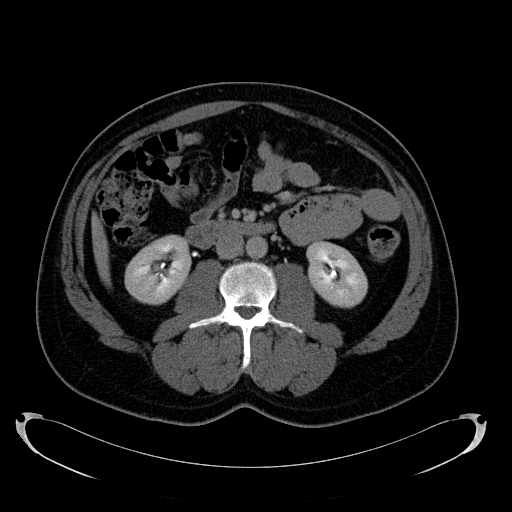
TECHNIQUE: Axial slice of a contrast-enhanced CT, soft-tissue window (W 450, L 110).
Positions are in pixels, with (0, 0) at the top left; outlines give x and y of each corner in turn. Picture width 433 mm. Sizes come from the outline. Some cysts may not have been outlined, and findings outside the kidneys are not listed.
FINDINGS:
1. The picture shows the right kidney, 67 × 48 mm; <outline>164 235 182 236 188 243 192 261 183 286 168 301 158 305 146 304 132 298 124 284 124 272 132 257 141 247</outline>.
2. The left kidney is seen (66 × 45 mm); <outline>328 241 345 247 355 256 367 280 367 291 362 301 351 308 335 307 313 290 307 274 309 264 306 249 311 243</outline>.